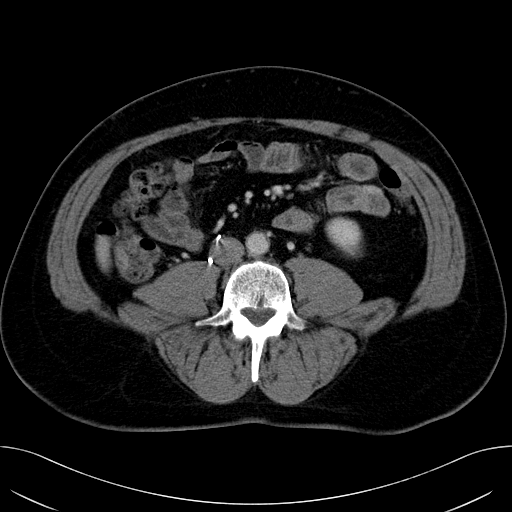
Picture 1: Venous-phase CT, axial slice, soft-tissue window (W 400, L 90).
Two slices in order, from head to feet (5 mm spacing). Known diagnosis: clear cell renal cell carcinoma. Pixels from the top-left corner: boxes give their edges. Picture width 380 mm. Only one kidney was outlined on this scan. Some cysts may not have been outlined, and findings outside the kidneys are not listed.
- Left kidney: 36 × 25 mm; box (left=324, top=216, right=363, bottom=257)
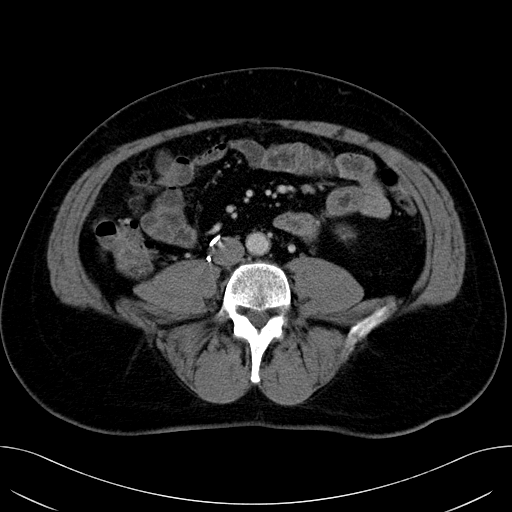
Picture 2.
- Left kidney: 16 × 10 mm, mean 20 HU; box (left=335, top=225, right=355, bottom=239)